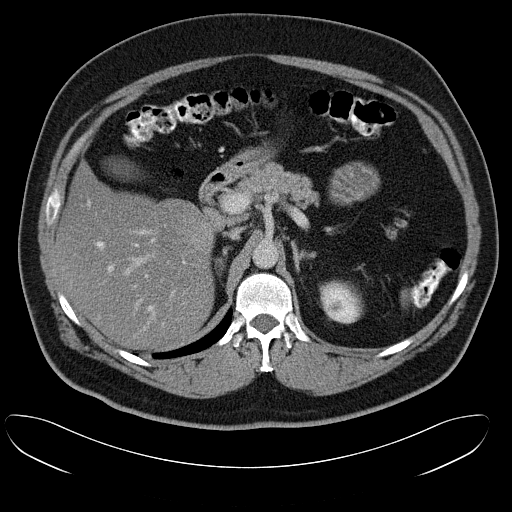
Picture 1: Venous-phase CT, axial slice, soft-tissue window (W 400, L 50).
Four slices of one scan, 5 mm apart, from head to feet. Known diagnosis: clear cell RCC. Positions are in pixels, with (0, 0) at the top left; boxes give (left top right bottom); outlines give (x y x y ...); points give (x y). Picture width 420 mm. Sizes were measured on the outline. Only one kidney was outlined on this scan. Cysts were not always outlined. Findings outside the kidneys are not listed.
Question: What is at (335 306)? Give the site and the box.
Answer: Outer part of the region outlined as a mass in the upper pole of the left kidney; box (333 305 338 309).
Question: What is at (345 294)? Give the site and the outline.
Answer: Left kidney, 42 mm in long axis; outline (334 280 351 284 359 294 363 305 362 313 357 321 342 323 329 318 320 301 320 285).
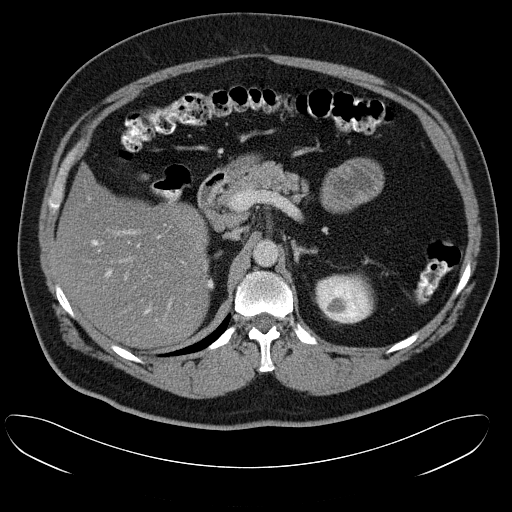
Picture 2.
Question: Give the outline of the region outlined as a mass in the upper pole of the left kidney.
Answer: Outline (335 297 343 299 346 304 345 311 339 313 331 312 327 309 327 304).
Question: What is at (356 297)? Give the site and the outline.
Answer: Left kidney, 53 × 44 mm; outline (333 274 360 274 367 279 373 291 372 313 354 323 339 323 328 318 315 302 317 281).
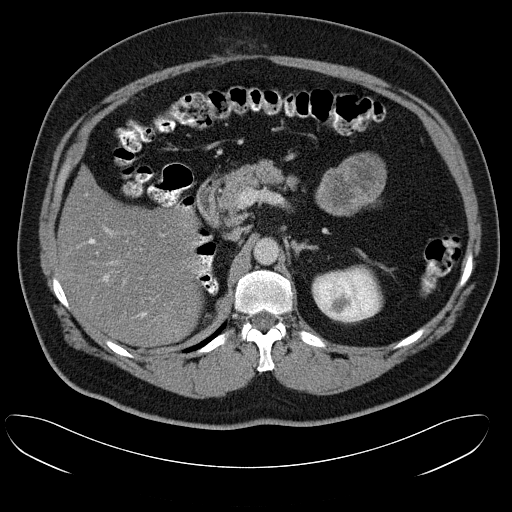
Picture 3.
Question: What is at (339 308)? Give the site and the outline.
Answer: Region outlined as a mass in the upper pole of the left kidney; outline (340 297 344 298 346 300 346 305 344 310 339 313 332 311 331 305 332 300).
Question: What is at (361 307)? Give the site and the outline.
Answer: Left kidney, 61 mm in long axis, mean 150 HU; outline (352 266 365 266 376 278 382 295 382 305 378 313 354 323 345 323 321 312 312 292 315 276).
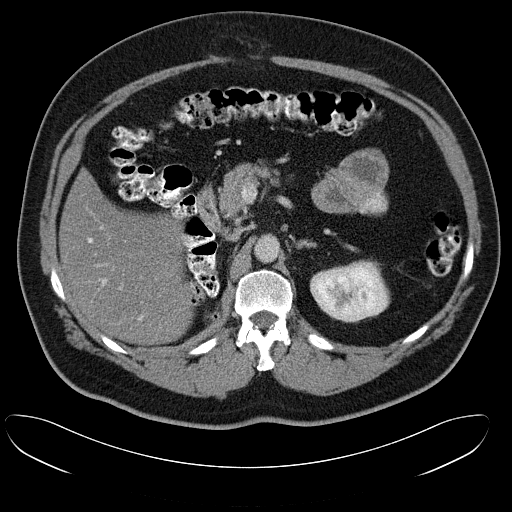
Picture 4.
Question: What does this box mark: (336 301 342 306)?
Answer: Outer part of the region outlined as a mass in the upper pole of the left kidney.
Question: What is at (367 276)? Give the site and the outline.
Answer: Left kidney, 68 × 54 mm, mean 150 HU; outline (360 260 376 262 389 290 389 303 383 311 357 322 346 322 326 314 316 303 310 290 310 280 315 273).